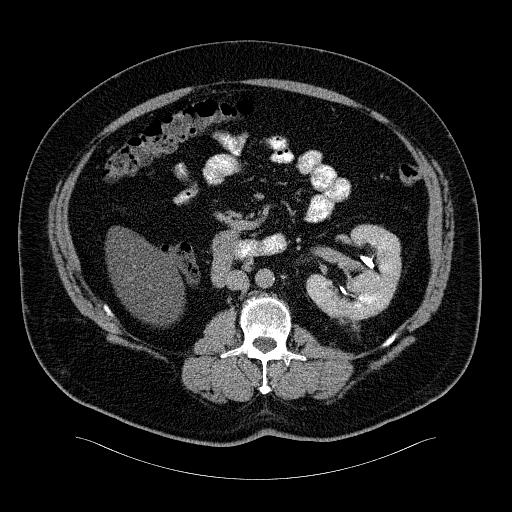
Picture 1: Axial slice of a contrast-enhanced CT, soft-tissue window (W 350, L 50).
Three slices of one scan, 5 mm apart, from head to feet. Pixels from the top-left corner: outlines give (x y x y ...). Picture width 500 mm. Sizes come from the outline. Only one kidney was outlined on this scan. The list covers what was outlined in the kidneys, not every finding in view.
- Left kidney: 105 × 78 mm, averaging 125 HU; outline (371 224 394 234 400 245 401 271 392 298 380 312 355 321 332 317 308 296 307 279 312 274 322 273 321 265 326 266 324 276 332 280 333 286 338 289 339 284 346 286 347 277 342 269 327 259 335 251 361 264 360 254 367 256 371 253 367 243 360 247 344 243 356 226)
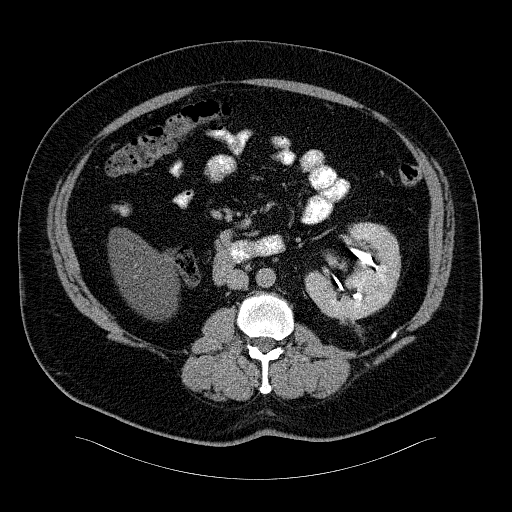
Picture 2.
- Left kidney (part 1 of 2): outline (327 257 335 257 339 263 345 261 346 265 345 271 336 266 331 267 327 261)
- Left kidney (part 2 of 2): outline (351 224 380 224 395 235 398 244 400 269 392 296 381 309 353 321 327 316 307 292 304 279 306 275 314 270 322 273 322 267 326 267 342 284 344 290 340 293 351 296 354 291 344 286 345 281 352 273 358 258 343 238)
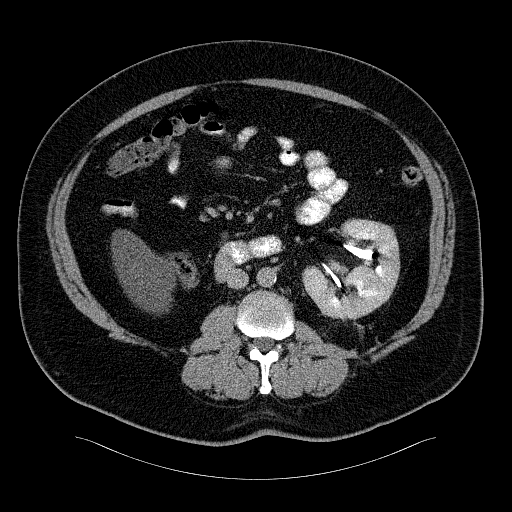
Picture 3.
- Left kidney: 109 mm in long axis; outline (350 219 365 219 392 227 398 244 399 269 388 300 371 312 355 319 324 315 303 285 303 269 313 265 322 270 321 263 327 263 331 259 349 271 361 263 361 260 343 247 345 240 340 228)